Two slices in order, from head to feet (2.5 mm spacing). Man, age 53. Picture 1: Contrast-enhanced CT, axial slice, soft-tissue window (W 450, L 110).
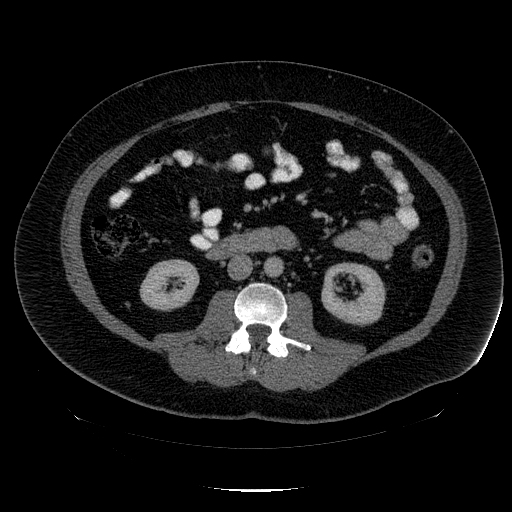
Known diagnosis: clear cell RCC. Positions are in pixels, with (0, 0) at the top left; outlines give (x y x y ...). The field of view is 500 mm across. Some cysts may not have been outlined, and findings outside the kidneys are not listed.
The picture shows the right kidney, 63 mm in long axis, mean 130 HU; outline (179 259 193 264 199 276 199 282 186 304 164 311 153 309 141 300 139 291 141 283 154 264 163 260). The picture shows the left kidney, 71 mm in long axis, averaging 125 HU; outline (348 262 363 264 375 270 385 288 385 301 379 319 368 325 355 325 342 322 323 307 321 291 328 267).
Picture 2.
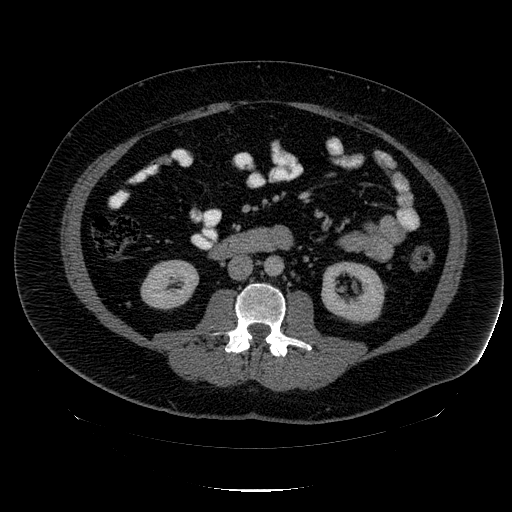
The right kidney is seen (61 × 48 mm, averaging 130 HU); outline (167 260 182 260 191 264 198 274 198 282 191 297 183 304 171 309 159 309 148 306 141 299 141 284 154 265). Left kidney: 70 × 59 mm, averaging 125 HU; outline (348 261 375 270 384 288 384 300 377 319 364 323 351 322 327 310 320 294 323 273 327 267).